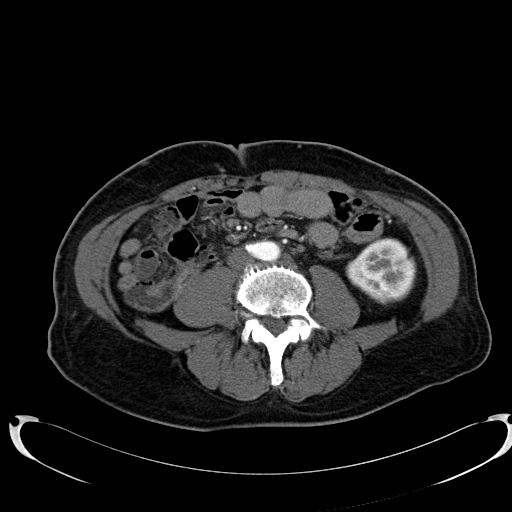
Axial slice of an arterial-phase CT, soft-tissue window (W 400, L 90).
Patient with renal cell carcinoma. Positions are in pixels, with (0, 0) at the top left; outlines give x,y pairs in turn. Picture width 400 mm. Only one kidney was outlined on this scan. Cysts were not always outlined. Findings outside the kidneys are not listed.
- Left kidney: 56 mm in long axis; outline (382,238,393,238,403,243,413,257,416,276,406,298,383,304,352,285,346,274,346,267,367,245)